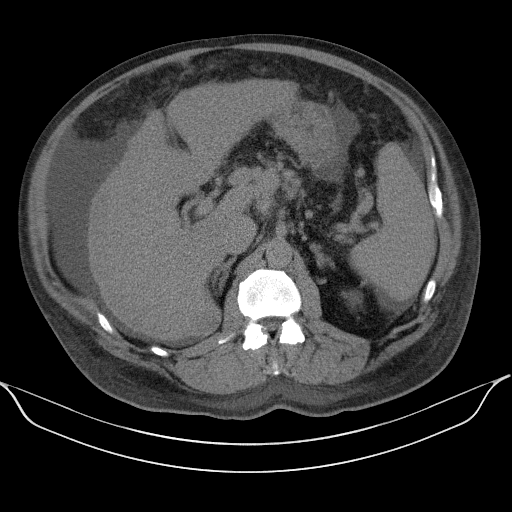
Picture 1: Contrast-enhanced CT (delayed phase), axial slice, soft-tissue window (W 360, L 60).
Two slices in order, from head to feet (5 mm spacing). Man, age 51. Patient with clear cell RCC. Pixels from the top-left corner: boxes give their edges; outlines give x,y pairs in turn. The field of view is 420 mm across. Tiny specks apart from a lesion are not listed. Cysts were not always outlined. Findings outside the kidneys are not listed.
[{"finding": "left kidney", "box": "(left=348, top=304, right=357, bottom=308)"}, {"finding": "edge of the tumor in the upper pole of the left kidney", "details": "14 mm in long axis", "outline": "(352,291,361,293,360,302,353,305,347,303,347,293)"}]
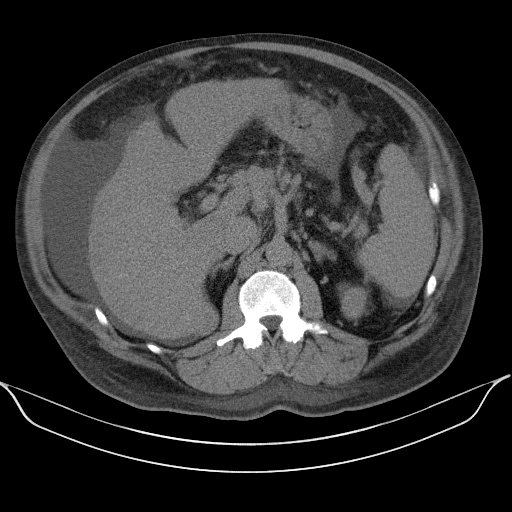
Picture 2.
[{"finding": "outer part of the tumor in the upper pole of the left kidney", "details": "33 × 23 mm", "outline": "(339,283,347,283,363,288,366,293,365,310,355,319,348,319,341,310,337,288)"}, {"finding": "left kidney", "outline": "(352,285,360,285,367,291,366,309,365,290)"}]